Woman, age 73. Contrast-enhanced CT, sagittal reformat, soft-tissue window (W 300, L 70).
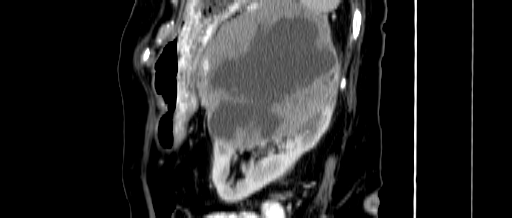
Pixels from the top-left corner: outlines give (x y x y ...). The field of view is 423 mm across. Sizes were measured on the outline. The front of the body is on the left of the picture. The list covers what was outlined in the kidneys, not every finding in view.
The picture shows the region outlined for the mass in the left kidney, outline (272 3 299 3 312 11 327 15 330 38 340 65 338 89 333 108 312 118 299 135 273 144 230 147 214 141 207 126 206 110 200 95 201 74 206 65 203 58 204 48 213 38 223 22 258 6 268 6). Left kidney: outline (327 109 333 110 328 129 317 144 301 155 284 174 238 202 225 202 221 199 212 180 213 143 219 142 230 148 273 145 299 135 312 118).
The mass in the left kidney proved to be clear cell renal cell carcinoma.